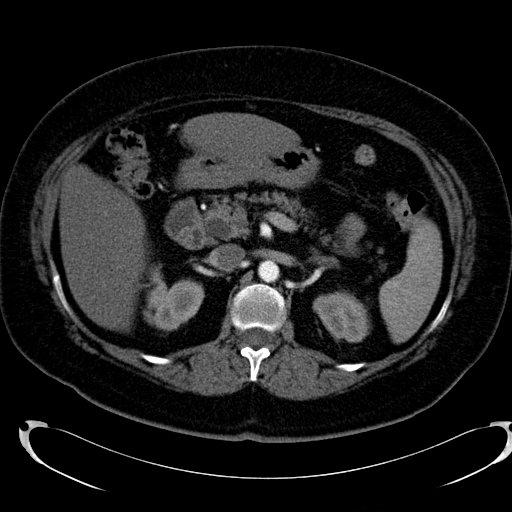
Picture 1: Arterial-phase CT, axial slice, soft-tissue window (W 400, L 90).
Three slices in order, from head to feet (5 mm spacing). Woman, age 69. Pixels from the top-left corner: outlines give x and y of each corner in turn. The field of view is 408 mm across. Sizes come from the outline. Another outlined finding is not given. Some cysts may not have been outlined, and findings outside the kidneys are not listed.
The picture shows the right kidney, 5.4 cm in long axis; <outline>155 265 160 265 162 279 168 288 179 280 188 279 200 282 204 295 198 311 171 330 149 324 142 312 150 288 149 273</outline>. The left kidney is seen (5.2 × 3.7 cm); <outline>340 291 355 296 367 310 369 332 358 342 335 339 312 308 316 296</outline>.
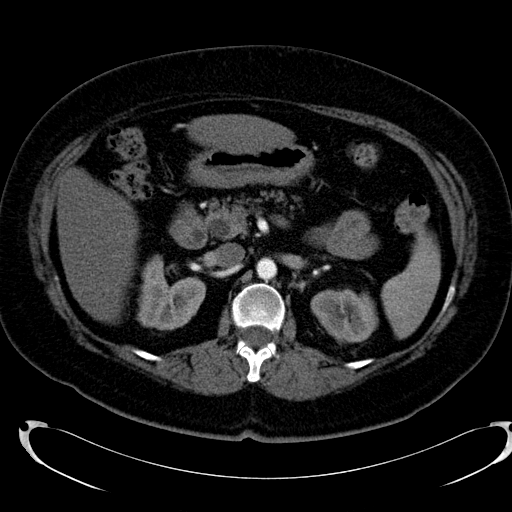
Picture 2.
The picture shows the right kidney, 6.2 × 5.9 cm; <outline>155 254 161 255 165 267 170 265 174 267 175 271 170 268 165 275 168 284 186 277 196 277 205 285 205 295 198 311 181 327 146 327 136 319 137 298 143 280 141 270</outline>. Left kidney: 5.7 × 4.4 cm; <outline>329 289 349 289 358 294 367 292 375 303 377 326 362 341 340 342 328 334 312 313 312 297</outline>.
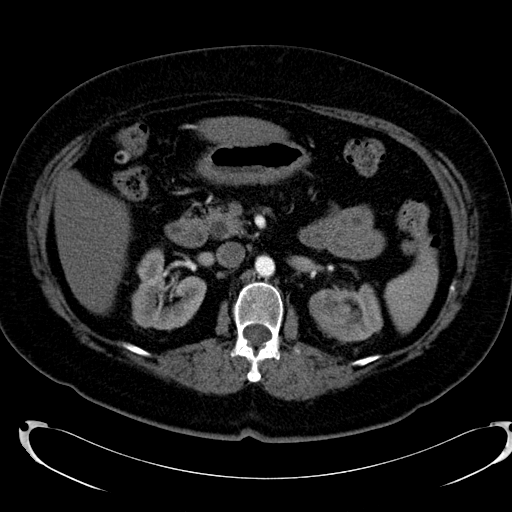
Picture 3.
The picture shows the right kidney, 6.7 × 6.3 cm; <outline>152 248 162 250 165 267 171 263 179 265 170 270 170 274 180 271 180 280 196 276 206 285 199 308 183 326 169 329 143 327 133 318 131 298 140 281 136 267</outline>. A tumor in the middle part of the left kidney is seen (3.0 cm in long axis); <outline>333 302 343 302 348 304 351 308 352 313 351 324 349 329 328 335 319 327 316 320 316 316 328 307 329 304</outline>. Left kidney: <outline>362 284 371 285 378 303 382 325 363 340 341 342 329 336 349 329 353 313 348 304 329 303 316 316 316 321 310 311 311 296 322 289 336 286 357 291</outline>.
Tissue diagnosis of the tumor in the middle part of the left kidney: renal cell carcinoma of the clear cell type.